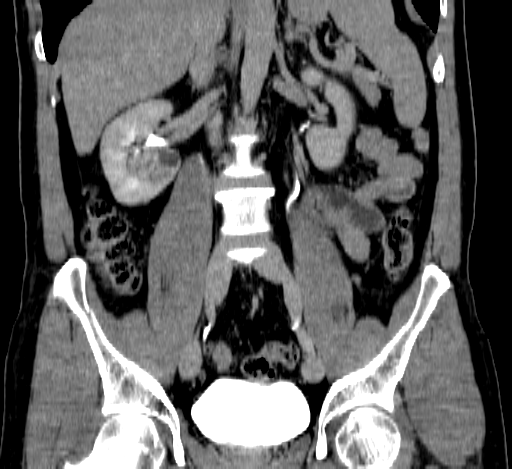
Contrast-enhanced CT (delayed phase), coronal reformat, soft-tissue window (W 300, L 70).
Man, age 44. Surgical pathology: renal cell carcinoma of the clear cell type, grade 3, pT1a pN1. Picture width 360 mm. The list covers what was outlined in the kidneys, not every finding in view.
| Finding | Details |
|---|---|
| Right kidney | – |
| Mass in the lower pole of the right kidney | 3.6 × 2.6 cm |
| Left kidney | – |